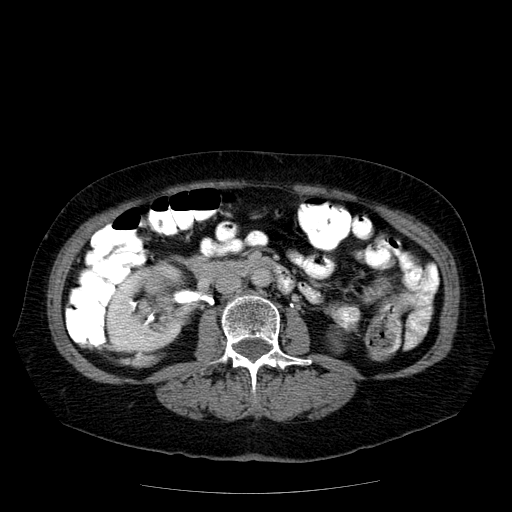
Delayed-phase CT, axial slice, soft-tissue window.
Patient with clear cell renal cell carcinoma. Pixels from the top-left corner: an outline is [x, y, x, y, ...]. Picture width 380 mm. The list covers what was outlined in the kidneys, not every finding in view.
The picture shows the right kidney, 78 × 57 mm; outline [163, 264, 176, 267, 178, 271, 176, 278, 179, 280, 176, 300, 182, 308, 173, 306, 167, 284, 156, 272, 151, 273, 146, 289, 148, 294, 154, 297, 157, 306, 167, 323, 180, 318, 184, 323, 177, 337, 164, 348, 152, 352, 122, 353, 113, 351, 108, 337, 107, 315, 118, 286, 134, 272, 143, 268]. The outer part of the mass in the right kidney is seen (44 × 16 mm); outline [152, 273, 160, 275, 167, 283, 168, 295, 173, 306, 182, 309, 187, 314, 186, 322, 180, 318, 169, 323, 166, 322, 163, 313, 156, 304, 154, 296, 148, 294, 147, 290, 148, 281]. The left kidney is seen (15 mm in long axis); outline [330, 334, 334, 334, 339, 339, 342, 345, 342, 349, 340, 351, 335, 350, 329, 338].